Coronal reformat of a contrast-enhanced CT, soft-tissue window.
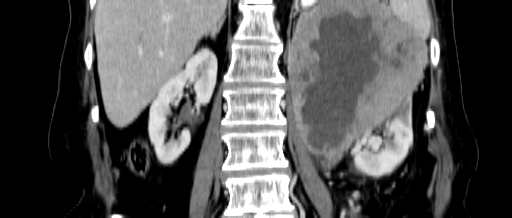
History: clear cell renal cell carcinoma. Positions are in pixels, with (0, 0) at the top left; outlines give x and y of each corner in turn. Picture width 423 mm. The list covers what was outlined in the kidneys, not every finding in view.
Right kidney: <outline>201 48 208 48 217 59 216 81 210 99 199 107 195 123 181 123 175 129 172 125 187 101 184 97 172 106 167 138 175 138 185 127 190 127 191 138 174 162 159 162 148 132 151 103 163 84 181 71 192 55</outline>. The picture shows the region outlined for the tumor in the left kidney, <outline>322 3 373 3 393 15 405 31 410 47 421 64 419 78 408 105 401 106 368 135 360 137 335 162 321 162 302 144 296 125 287 68 293 30 301 13</outline>. Left kidney: 71 × 42 mm; <outline>410 104 413 140 407 156 388 175 373 178 362 174 354 166 350 153 353 143 362 136 369 135 402 106</outline>.